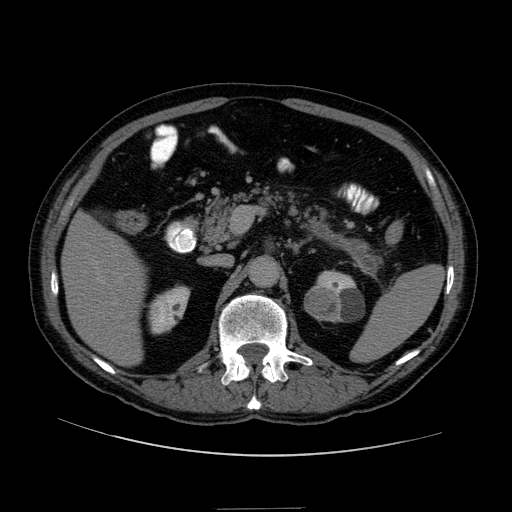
Picture 1: Axial slice of a contrast-enhanced CT, soft-tissue window.
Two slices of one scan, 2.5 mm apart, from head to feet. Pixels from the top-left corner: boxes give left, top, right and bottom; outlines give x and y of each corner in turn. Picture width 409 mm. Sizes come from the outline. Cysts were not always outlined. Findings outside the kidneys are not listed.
| Finding | Details | Position |
|---|---|---|
| Right kidney | 49 × 29 mm | <outline>176 284 188 286 190 296 185 311 176 326 168 332 158 335 149 333 146 318 148 302 155 295</outline> |
| Left renal mass | 50 × 31 mm | <outline>335 283 337 285 333 288 337 292 344 288 357 288 363 299 364 313 360 319 349 322 339 317 334 321 318 321 304 310 304 295 315 285 331 287</outline> |
| Left kidney (part 1 of 2) | 34 × 17 mm | <outline>326 269 335 269 351 275 357 287 345 287 337 291 334 288 337 285 335 283 331 286 315 284 315 280 319 272</outline> |
| Left kidney (part 2 of 2) | – | <outline>337 318 339 318 345 322 344 322 332 322 335 321</outline> |
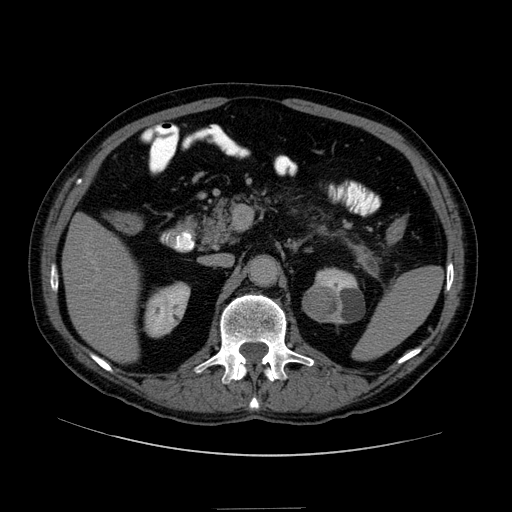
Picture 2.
| Finding | Details | Position |
|---|---|---|
| Edge of the cyst in the upper pole of the right kidney | 6 × 3 mm | <box>152 288 157 293</box> |
| Right kidney | 53 × 32 mm | <outline>176 281 189 285 190 295 186 309 176 326 160 338 147 336 143 328 146 300 150 295 157 292 158 287</outline> |
| Left renal mass | 52 × 31 mm | <outline>316 284 328 285 338 291 346 287 355 288 362 295 364 312 360 319 351 322 346 322 339 317 332 322 318 322 302 311 301 300 305 291</outline> |
| Left kidney (part 1 of 2) | 39 mm in long axis | <outline>333 267 343 269 355 275 360 290 346 287 338 290 328 284 314 284 315 273 316 270</outline> |
| Left kidney (part 2 of 2) | – | <outline>337 318 339 318 347 323 342 323 338 325 333 323</outline> |